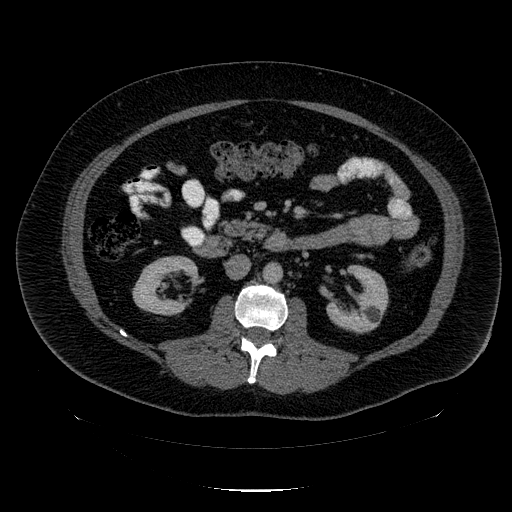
Picture 1: Axial slice of a contrast-enhanced CT, soft-tissue window (W 450, L 110).
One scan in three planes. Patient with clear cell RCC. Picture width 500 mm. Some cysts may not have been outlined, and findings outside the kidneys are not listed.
Right kidney. The left kidney is seen. A cyst in the middle part of the left kidney is seen (1.9 × 1.6 cm).
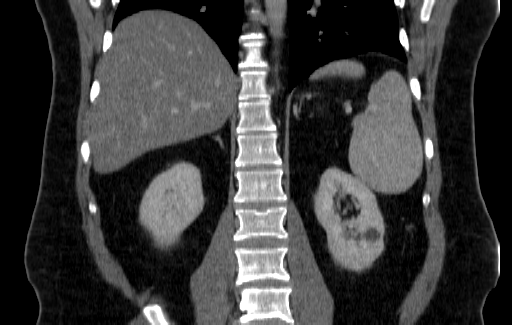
Picture 2: Contrast-enhanced CT, coronal reformat, soft-tissue window (W 450, L 110).
The right kidney is seen (9.1 × 6.0 cm). The left kidney is seen (10.9 cm in long axis). Cyst in the middle part of the left kidney: 1.8 × 1.5 cm.
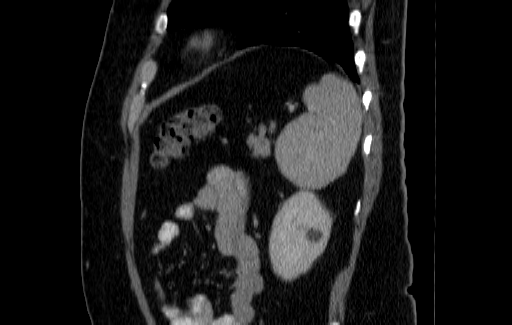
Picture 3: Contrast-enhanced CT, sagittal reformat, soft-tissue window (W 450, L 110).
The left kidney is seen (9.4 × 5.7 cm). Cyst in the middle part of the left kidney: 1.8 × 1.5 cm.
Whole cyst in the middle part of the left kidney: 1.9 × 1.6 × 1.5 cm (long axis, short axis, height); volume about 2.1 mL.